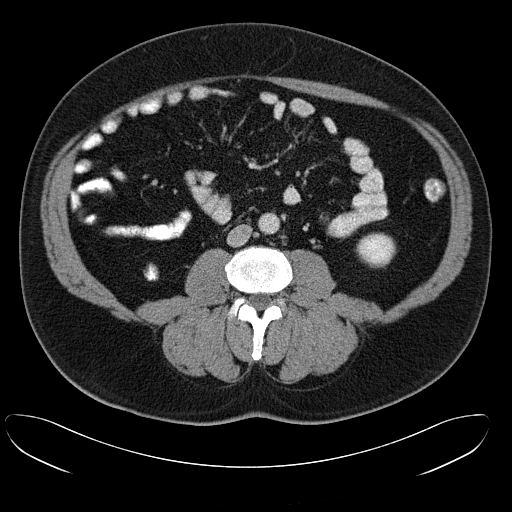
Picture 1: Venous-phase CT, axial slice, soft-tissue window (W 400, L 50).
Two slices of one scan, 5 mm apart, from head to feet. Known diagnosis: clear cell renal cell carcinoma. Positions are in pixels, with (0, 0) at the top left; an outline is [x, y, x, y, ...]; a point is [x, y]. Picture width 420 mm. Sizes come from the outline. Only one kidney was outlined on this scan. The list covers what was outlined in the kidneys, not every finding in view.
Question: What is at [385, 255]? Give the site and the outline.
Answer: Left kidney, 3.2 cm in long axis, mean 140 HU; outline [371, 233, 383, 233, 393, 240, 395, 245, 395, 252, 388, 264, 379, 267, 372, 267, 361, 261, 358, 256, 357, 246, 359, 240].
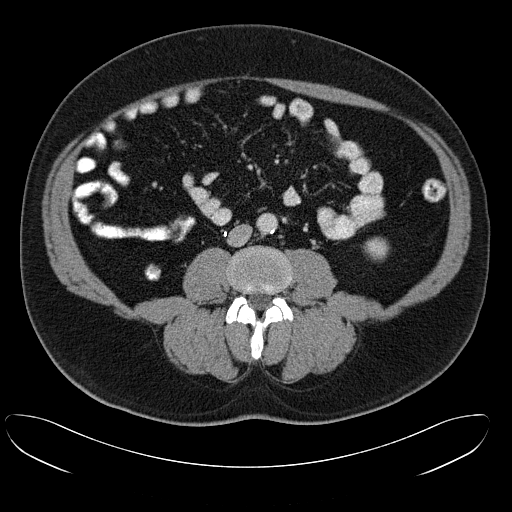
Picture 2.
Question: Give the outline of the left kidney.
Answer: Outline [378, 237, 388, 241, 389, 249, 384, 259, 373, 260, 368, 257, 363, 247, 366, 240], 2.2 × 1.9 cm, about 75 HU.